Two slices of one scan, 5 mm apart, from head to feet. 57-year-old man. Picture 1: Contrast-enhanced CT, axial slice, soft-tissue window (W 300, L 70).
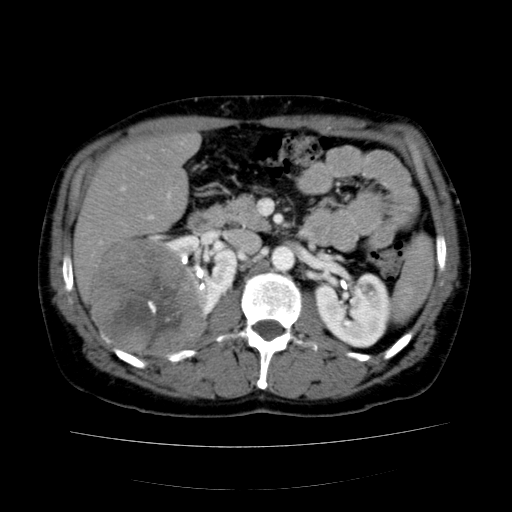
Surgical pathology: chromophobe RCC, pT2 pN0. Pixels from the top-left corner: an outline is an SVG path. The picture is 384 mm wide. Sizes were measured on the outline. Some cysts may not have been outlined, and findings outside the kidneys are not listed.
FINDINGS:
1. A right renal mass is seen (97 × 84 mm, mean 60 HU); outline M145 237L159 239L178 252L183 264L190 268L202 295L206 317L205 331L194 345L164 356L137 354L112 346L101 336L89 312L88 294L92 277L102 256L110 247L121 241Z.
2. The picture shows the right kidney, outline M191 234L234 252L237 263L233 282L207 316L204 311V298L192 272L183 263L180 254L164 241Z.
3. Left kidney: 62 mm in long axis; outline M364 273H370L384 282L388 292L387 325L383 335L375 343L366 347H355L338 339L327 328L318 311L315 289L323 282L349 275L356 277Z.
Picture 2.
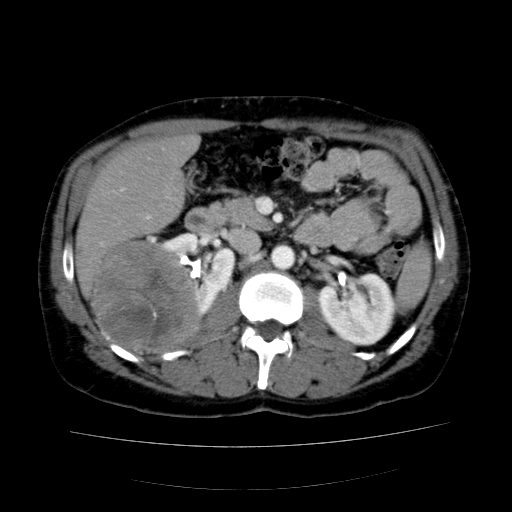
FINDINGS:
1. Right renal mass: 93 × 80 mm, mean 60 HU; outline M144 239L158 241L179 255L181 263L195 284L202 316L201 329L188 345L161 353L140 354L108 340L102 335L90 308L93 280L104 255L120 243Z.
2. Right kidney: outline M186 232L229 248L235 257L230 281L203 316L195 284L181 263L179 255L163 242Z.
3. Left kidney: 61 × 55 mm; outline M374 273L390 289L394 305L393 320L387 334L376 343L358 345L340 338L326 323L319 303V291L332 280Z.